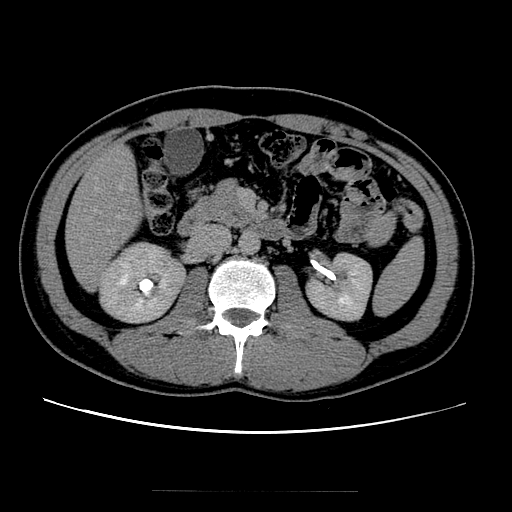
TECHNIQUE: Contrast-enhanced CT (delayed phase), axial slice, soft-tissue window (W 300, L 70).
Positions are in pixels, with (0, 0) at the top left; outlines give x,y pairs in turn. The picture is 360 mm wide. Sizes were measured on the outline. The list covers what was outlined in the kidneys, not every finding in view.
FINDINGS:
1. The picture shows the right kidney, 6.6 × 5.6 cm, about 125 HU; outline (145,241,162,246,181,261,186,270,185,281,171,306,158,318,140,323,125,322,108,314,100,305,98,294,100,276,124,247,134,242).
2. The picture shows the left kidney, 5.0 × 4.8 cm, mean 115 HU; outline (342,252,366,260,372,274,371,287,363,314,358,319,350,321,338,320,321,313,310,303,305,290,309,274,318,269,325,259,332,258).